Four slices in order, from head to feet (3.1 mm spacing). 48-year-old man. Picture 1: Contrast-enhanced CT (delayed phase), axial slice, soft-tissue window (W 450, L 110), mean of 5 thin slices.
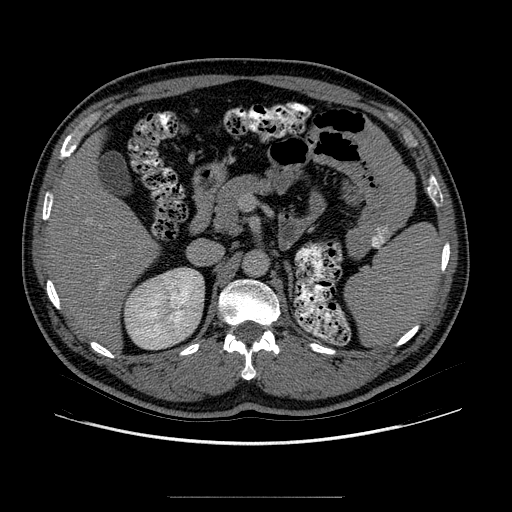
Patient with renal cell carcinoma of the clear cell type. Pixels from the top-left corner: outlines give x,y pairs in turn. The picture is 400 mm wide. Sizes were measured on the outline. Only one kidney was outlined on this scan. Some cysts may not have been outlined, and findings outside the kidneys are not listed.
- Right kidney: 7.5 × 5.7 cm, mean 180 HU; outline (185,267,197,271,204,280,204,304,201,319,192,334,169,347,150,349,134,344,124,316,126,301,133,289,142,282,173,269)
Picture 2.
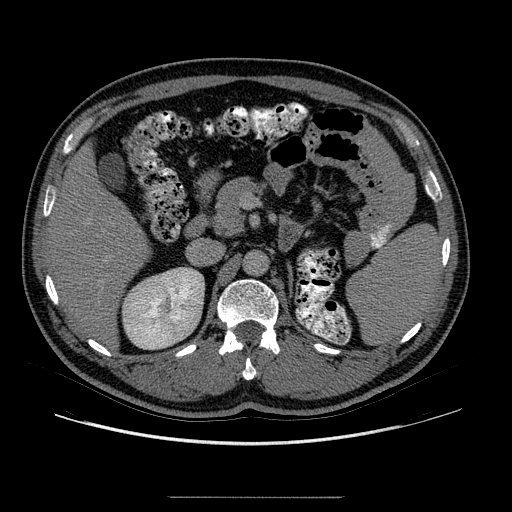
- Right kidney: 7.7 × 5.8 cm, mean 180 HU; outline (179,267,199,271,204,277,204,301,200,320,192,333,168,347,147,349,133,345,124,328,122,307,133,286,150,276)
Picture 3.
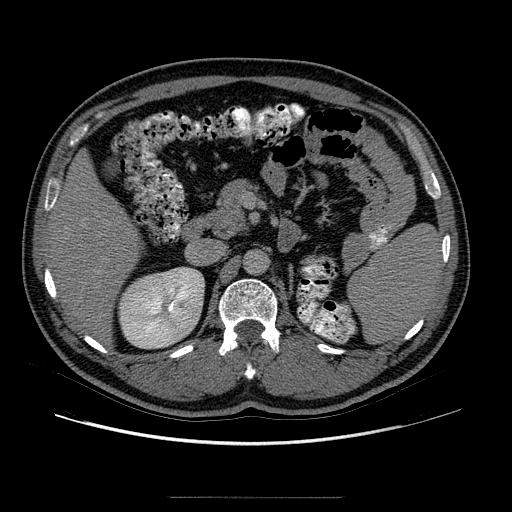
- Right kidney: 7.8 × 5.9 cm, averaging 180 HU; outline (178,267,198,270,204,278,204,298,199,320,193,330,167,347,143,348,133,346,123,332,119,315,120,301,130,284,143,276)
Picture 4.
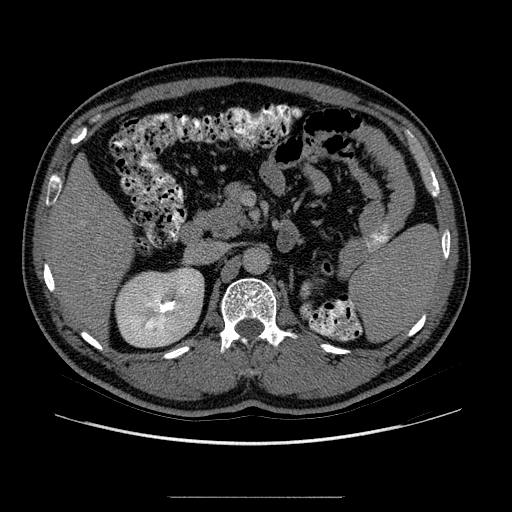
- Right kidney: 7.9 × 6.2 cm, averaging 180 HU; outline (180,268,198,270,204,279,201,311,194,326,180,339,165,346,138,347,122,337,115,315,115,303,125,282,147,271,167,273)